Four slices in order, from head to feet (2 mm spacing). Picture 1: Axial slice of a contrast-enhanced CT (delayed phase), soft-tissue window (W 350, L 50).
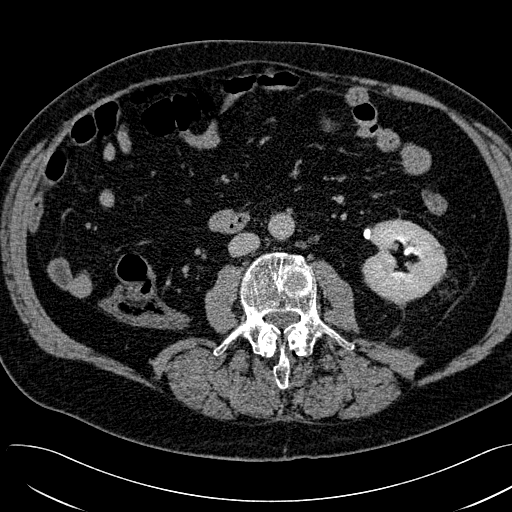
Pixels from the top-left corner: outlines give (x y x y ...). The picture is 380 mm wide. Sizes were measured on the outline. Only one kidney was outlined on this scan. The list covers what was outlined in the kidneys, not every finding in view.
The picture shows the left kidney, 6.5 cm in long axis; outline (398 218 410 221 433 234 443 247 447 262 445 274 437 284 420 297 403 304 389 301 370 289 364 280 362 270 365 260 378 252 370 239 373 226 379 222).
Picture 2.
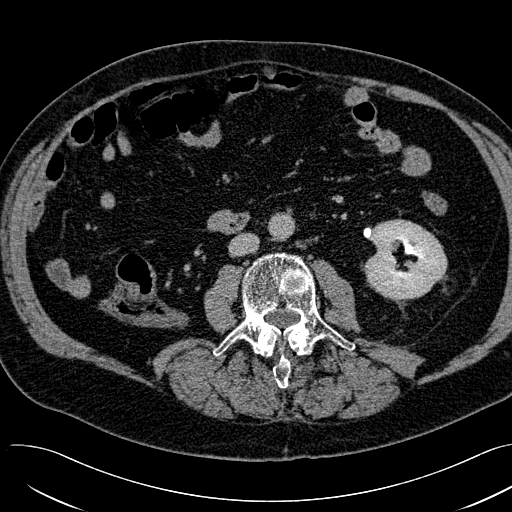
Left kidney: 6.4 × 5.9 cm; outline (394 219 411 221 433 233 443 247 447 259 447 268 443 279 424 294 401 301 385 297 370 287 364 269 366 261 376 252 370 239 373 227 378 223).
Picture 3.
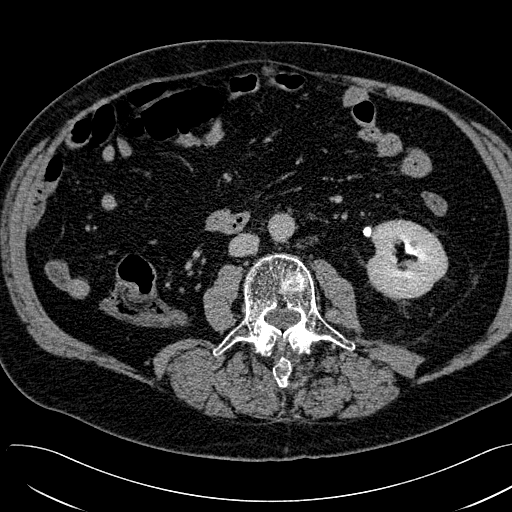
The picture shows the left kidney, 6.4 × 5.8 cm; outline (394 219 414 222 434 233 442 245 448 262 444 277 423 294 395 300 378 291 369 282 365 266 375 253 371 236 374 227).
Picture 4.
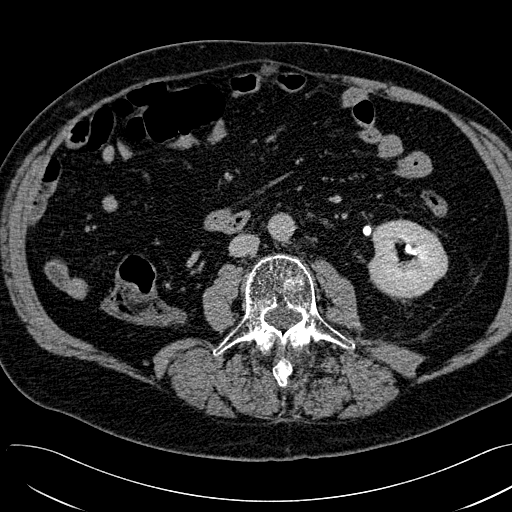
The left kidney is seen (6.3 cm in long axis); outline (409 220 436 233 447 256 448 267 445 274 420 295 409 298 392 297 376 288 370 280 368 264 375 253 372 233 375 227 387 221).